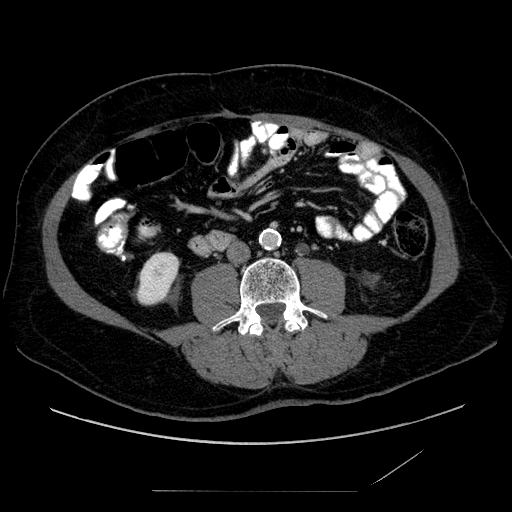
Picture 1: Axial slice of a contrast-enhanced CT, soft-tissue window.
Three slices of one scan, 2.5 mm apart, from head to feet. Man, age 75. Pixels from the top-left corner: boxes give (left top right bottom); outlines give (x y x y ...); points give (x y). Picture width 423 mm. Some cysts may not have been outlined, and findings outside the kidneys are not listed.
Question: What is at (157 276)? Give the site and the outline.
Answer: Right kidney, 50 mm in long axis; outline (156 252 171 252 178 258 179 265 170 289 162 301 151 305 143 305 137 300 136 293 139 273 144 262).
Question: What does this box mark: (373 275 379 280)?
Answer: Left kidney, 6 mm in long axis.
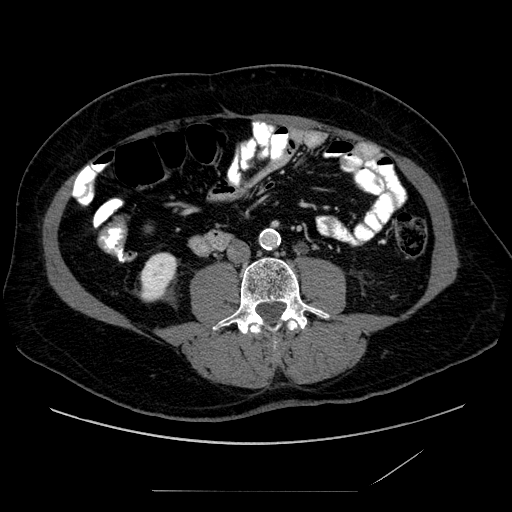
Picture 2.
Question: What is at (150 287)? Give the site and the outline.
Answer: Right kidney, 46 × 28 mm; outline (168 252 176 259 177 265 174 278 162 299 148 302 143 301 139 293 141 288 140 275 144 264 153 254).
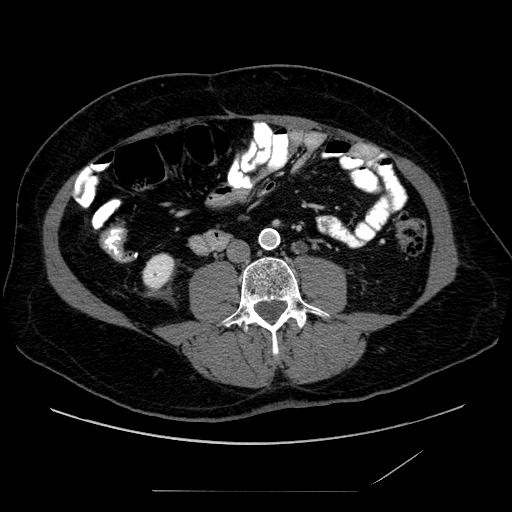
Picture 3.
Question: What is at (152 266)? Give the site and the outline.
Answer: Right kidney, 40 × 25 mm; outline (159 253 166 253 171 255 174 262 174 269 171 280 159 291 156 296 145 296 142 273 146 262 153 255).